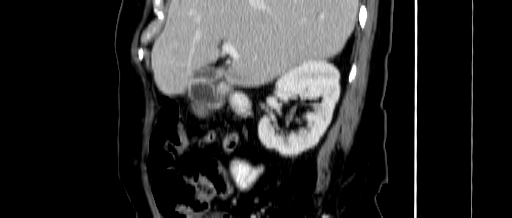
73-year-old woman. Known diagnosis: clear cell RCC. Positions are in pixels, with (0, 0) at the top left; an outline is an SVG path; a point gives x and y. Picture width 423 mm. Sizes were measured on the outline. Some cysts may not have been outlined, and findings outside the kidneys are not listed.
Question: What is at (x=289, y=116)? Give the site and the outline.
Answer: Right kidney (part 1 of 2); outline M293 107L294 111L291 120L287 125L286 116Z.
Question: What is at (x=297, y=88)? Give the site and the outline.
Answer: Right kidney (part 2 of 2), 89 × 57 mm; outline M305 61H329L339 73V97L328 126L317 144L296 156H282L273 149L265 147L259 138L258 125L268 111L266 98L273 93L278 79Z.
Sagittal reformat of a contrast-enhanced CT, soft-tissue window (W 300, L 70).